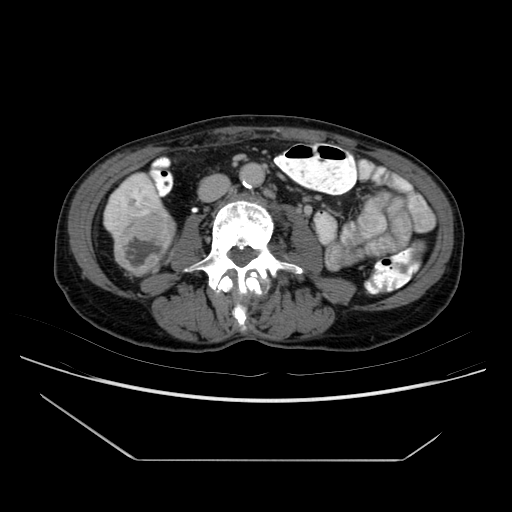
Picture 1: Axial slice of a contrast-enhanced CT, soft-tissue window (W 450, L 110).
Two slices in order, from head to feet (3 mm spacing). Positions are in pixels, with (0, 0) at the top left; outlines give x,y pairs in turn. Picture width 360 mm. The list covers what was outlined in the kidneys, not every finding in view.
| Finding | Details | Position |
|---|---|---|
| Right kidney | averaging 200 HU | outline (142,172,153,182,171,215,158,210,140,214,119,231,114,243,102,223,104,206,119,182,131,174) |
| Mass in the right kidney | 5.1 × 3.9 cm, about 115 HU | outline (150,211,170,215,176,224,176,237,158,271,136,276,119,267,114,257,114,245,119,231,135,218) |
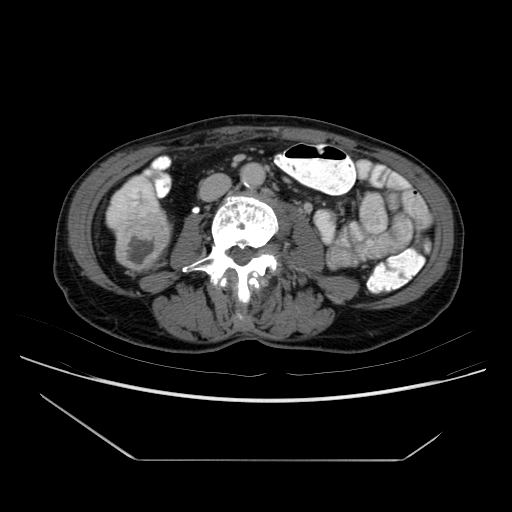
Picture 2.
| Finding | Details | Position |
|---|---|---|
| Right kidney | averaging 195 HU | outline (140,175,151,182,166,217,158,213,143,215,120,232,116,240,106,223,110,198,127,179) |
| Mass in the right kidney | 4.7 × 3.6 cm, averaging 115 HU | outline (162,215,172,223,172,232,158,268,140,272,118,263,115,245,120,232,143,216) |
The mass in the right kidney proved to be clear cell RCC.